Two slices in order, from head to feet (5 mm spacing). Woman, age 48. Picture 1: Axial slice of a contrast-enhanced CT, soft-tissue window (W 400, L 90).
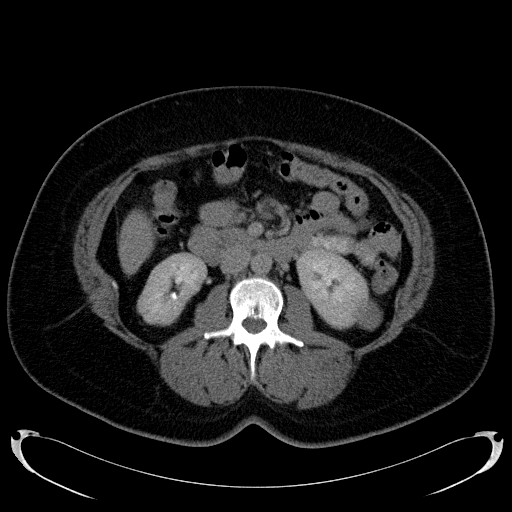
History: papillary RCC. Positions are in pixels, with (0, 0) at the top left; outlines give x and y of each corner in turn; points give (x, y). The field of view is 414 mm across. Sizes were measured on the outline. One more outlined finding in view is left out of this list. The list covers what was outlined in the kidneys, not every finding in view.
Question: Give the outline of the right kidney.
Answer: <outline>185 251 200 258 206 265 207 277 177 320 166 326 144 322 136 310 136 304 151 269 174 253</outline>, 6.9 × 4.0 cm, about 120 HU.
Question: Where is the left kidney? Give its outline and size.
Answer: <outline>322 249 337 253 364 276 369 297 355 308 353 326 343 329 329 326 301 289 296 261 303 251</outline>, 7.3 × 4.8 cm, averaging 125 HU.
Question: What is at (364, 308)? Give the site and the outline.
Answer: Outer part of the mass in the left kidney, 2.6 × 2.3 cm; <outline>369 298 376 302 382 314 381 320 378 326 370 330 357 326 355 323 354 316 356 307 362 301</outline>.
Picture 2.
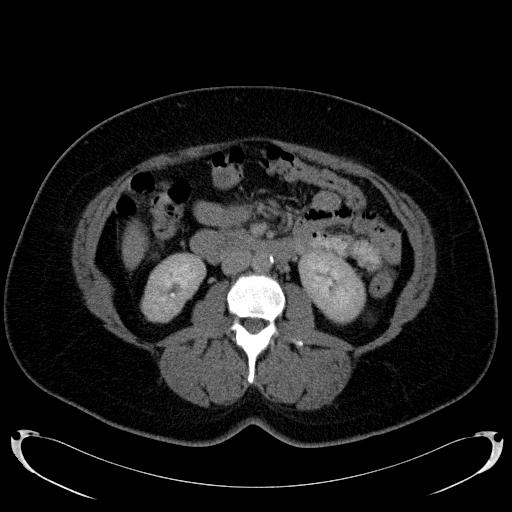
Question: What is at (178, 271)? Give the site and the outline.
Answer: Right kidney, 6.7 × 4.0 cm, about 120 HU; <outline>187 252 198 256 205 265 206 275 192 298 186 301 181 312 170 321 156 323 147 321 140 309 140 302 150 271 173 253</outline>.
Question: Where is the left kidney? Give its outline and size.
Answer: <outline>312 250 330 251 349 263 361 277 365 289 364 308 351 322 339 325 330 321 308 296 301 285 298 262 303 254</outline>, 6.8 × 4.4 cm, about 125 HU.